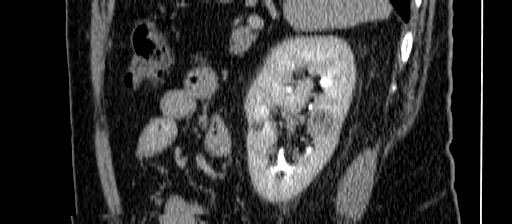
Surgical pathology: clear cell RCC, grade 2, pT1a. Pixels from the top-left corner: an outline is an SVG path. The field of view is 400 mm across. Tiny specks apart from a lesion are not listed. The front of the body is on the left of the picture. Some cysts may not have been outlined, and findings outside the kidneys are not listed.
| Finding | Details | Position |
|---|---|---|
| Cyst in the middle part of the left kidney | 11 mm in long axis | outline M252 122H264L261 130H253L251 126Z |
| Left kidney | 141 mm in long axis | outline M292 35H336L347 42L352 51L356 81L335 149L323 168L298 197L281 204L266 201L253 187L248 168L246 139L249 126L244 110L246 93L265 58L278 42Z |
| Mass in the middle part of the left kidney | 24 × 23 mm, about 60 HU | outline M318 109H323L326 112H331L336 122V130L323 137L312 136L309 133L307 126L308 119L312 112Z |
Delayed-phase CT, sagittal reformat, soft-tissue window (W 360, L 60).